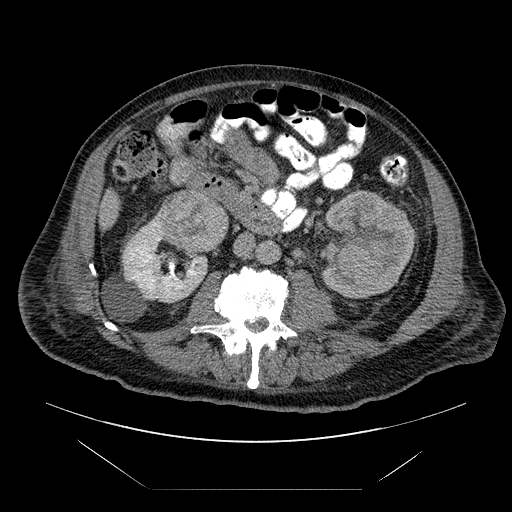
TECHNIQUE: Contrast-enhanced CT, axial slice, soft-tissue window (W 360, L 60).
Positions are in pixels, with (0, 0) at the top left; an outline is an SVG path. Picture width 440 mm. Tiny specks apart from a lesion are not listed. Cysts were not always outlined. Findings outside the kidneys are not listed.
FINDINGS:
1. Right renal cyst: 44 × 38 mm, averaging 15 HU; outline M117 276L133 281L140 287L147 307L139 318L133 321L122 322L109 318L101 297L102 286L106 279Z.
2. The right kidney is seen; outline M157 214L161 236L167 243H161L159 250H174L175 248L178 250L175 253L179 258L184 257L182 251L190 256L203 253L207 258V271L202 282L187 297L172 303L147 300L140 287L133 281L124 279L122 274L120 257L127 240Z.
3. A right renal mass is seen (62 × 54 mm, mean 85 HU); outline M187 189L202 193L222 205L228 216V228L216 248L189 255L163 239L158 213L165 196Z.
4. The picture shows the left kidney, averaging 80 HU; outline M357 190L373 192L385 201L370 216L368 222H364V217H361L359 227L346 233L336 255L339 274L360 294L368 297L348 298L330 289L322 278L332 237L336 236L326 223V213L333 203Z.
5. A cyst in the left kidney is seen (84 × 61 mm); outline M381 203H392L405 211L414 229L413 250L397 284L387 291L366 296L342 277L338 269L337 254L343 237L359 227L361 217H364V222L368 223L370 216Z.